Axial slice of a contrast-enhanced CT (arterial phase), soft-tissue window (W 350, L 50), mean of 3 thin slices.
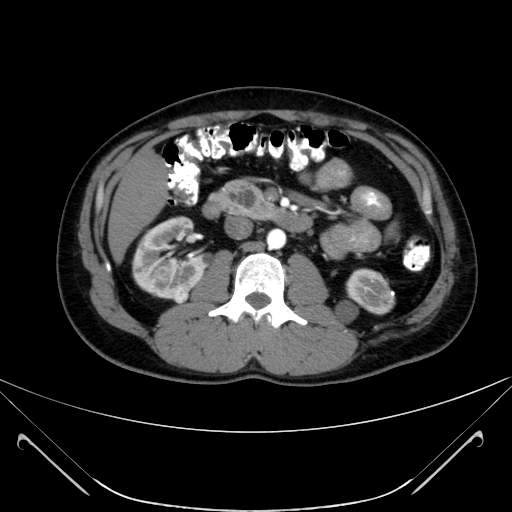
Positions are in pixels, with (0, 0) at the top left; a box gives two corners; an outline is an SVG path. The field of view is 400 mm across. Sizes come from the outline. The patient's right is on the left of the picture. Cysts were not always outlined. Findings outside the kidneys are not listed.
FINDINGS:
1. The picture shows the right kidney, 6.8 × 5.7 cm; outline M183 216L192 221L199 239L193 243H180L174 255L202 248L204 253L202 261L208 265L188 295L185 288L178 285L172 293L175 301L159 298L141 289L135 282L133 255L148 229L171 218Z.
2. Cyst in the middle part of the right kidney: 1.0 cm in long axis, about 10 HU; box x1=203 y1=253 x2=213 y2=264.
3. Cyst in the lower pole of the left kidney: 1.9 × 1.8 cm, mean 15 HU; outline M343 300H350L357 305L358 309V312L356 317L347 323H343L338 321L335 315V308L336 305Z.
4. Left kidney: 4.2 cm in long axis, mean 85 HU; outline M364 268L370 269L379 273L387 279L390 288L395 294V303L390 311L382 314H375L349 299L346 289V283L349 276L354 270Z.